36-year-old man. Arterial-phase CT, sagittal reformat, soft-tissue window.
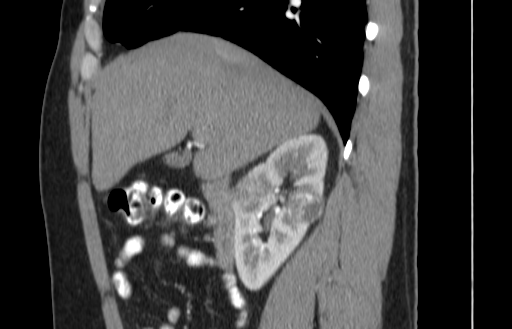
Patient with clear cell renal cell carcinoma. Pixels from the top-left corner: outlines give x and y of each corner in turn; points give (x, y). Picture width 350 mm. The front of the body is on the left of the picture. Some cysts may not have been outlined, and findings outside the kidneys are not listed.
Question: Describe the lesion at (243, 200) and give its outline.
Answer: Tumor in the right kidney, 2.7 × 2.3 cm; <outline>249 173 260 177 266 186 266 192 254 211 245 211 235 205 233 194 234 187 238 181</outline>.
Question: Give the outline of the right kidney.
Answer: <outline>315 133 324 138 327 150 323 195 310 186 301 186 290 194 286 207 294 220 311 223 300 242 271 277 258 290 250 290 241 281 236 264 234 203 244 212 254 211 266 193 267 187 260 177 249 172 251 168 261 163 276 146 288 139</outline>.